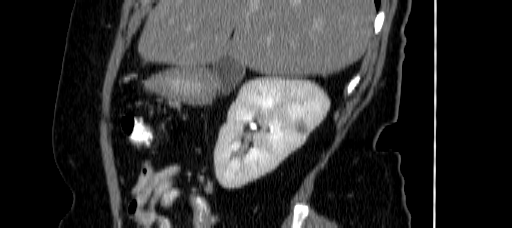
Sagittal reformat of a contrast-enhanced CT (delayed phase), soft-tissue window (W 400, L 90).
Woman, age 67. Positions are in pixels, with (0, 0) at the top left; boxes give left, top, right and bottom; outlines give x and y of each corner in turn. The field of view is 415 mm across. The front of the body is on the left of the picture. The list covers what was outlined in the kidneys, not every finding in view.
The picture shows the right kidney, 114 × 70 mm; <outline>256 77 301 77 312 80 327 92 329 106 326 117 310 132 301 147 276 168 241 187 223 187 219 184 215 175 214 148 219 129 226 119 231 102 236 98 242 83</outline>. The edge of the cyst in the middle part of the right kidney is seen (10 mm in long axis); <box>296 120 305 131</box>.